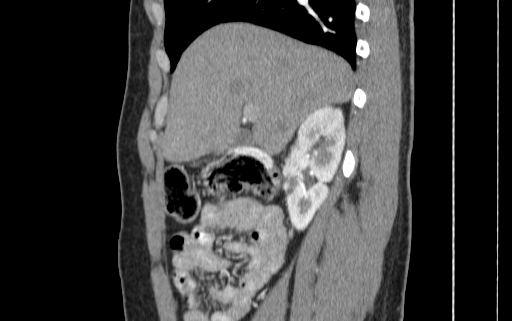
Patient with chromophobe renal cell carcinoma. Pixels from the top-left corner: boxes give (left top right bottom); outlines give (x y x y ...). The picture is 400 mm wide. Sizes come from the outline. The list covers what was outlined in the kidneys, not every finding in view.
The picture shows a cyst in the right kidney, 0.7 cm in long axis; box (285 188 292 195). The picture shows the right kidney, 10.1 × 4.0 cm; outline (321 107 338 107 342 111 345 131 340 159 335 172 326 183 327 191 323 201 305 228 298 229 291 222 286 197 293 190 284 188 283 169 301 123 307 115).
Sagittal reformat of a contrast-enhanced CT (arterial phase), soft-tissue window (W 400, L 40).